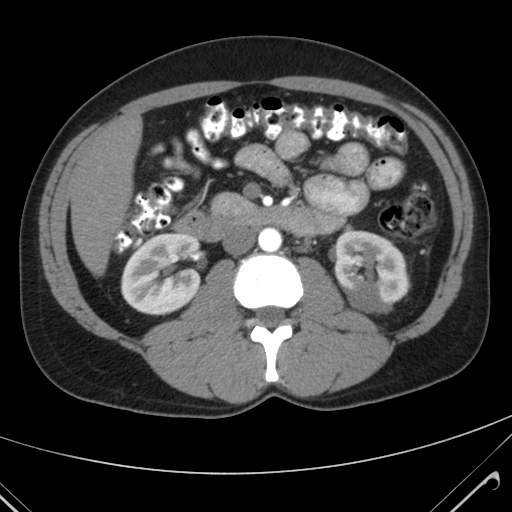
TECHNIQUE: Arterial-phase CT, axial slice, soft-tissue window (W 400, L 40), mean of 3 thin slices.
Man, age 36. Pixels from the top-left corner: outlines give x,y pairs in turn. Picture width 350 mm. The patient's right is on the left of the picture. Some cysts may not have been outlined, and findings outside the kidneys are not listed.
FINDINGS:
1. Right kidney: 65 mm in long axis; outline (160,234,184,234,194,237,199,243,198,260,179,261,172,271,173,273,186,268,193,268,199,273,198,289,188,303,165,314,140,312,126,303,121,290,122,275,128,258,149,238).
2. The picture shows the left kidney, 60 × 45 mm; outline (359,230,391,241,401,252,408,281,407,293,392,304,386,304,373,283,360,282,350,289,344,289,335,271,336,244,342,233).